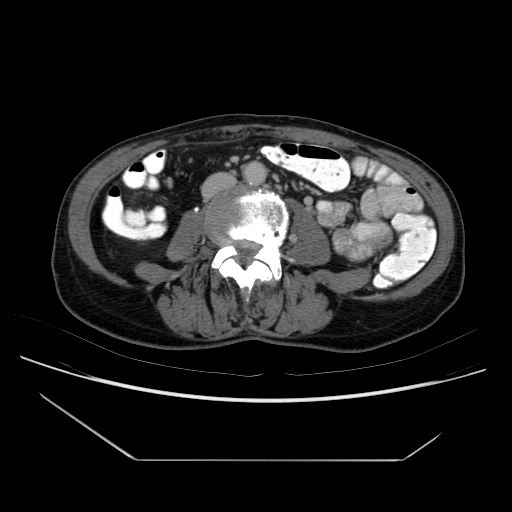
Axial slice of a contrast-enhanced CT, soft-tissue window (W 450, L 110).
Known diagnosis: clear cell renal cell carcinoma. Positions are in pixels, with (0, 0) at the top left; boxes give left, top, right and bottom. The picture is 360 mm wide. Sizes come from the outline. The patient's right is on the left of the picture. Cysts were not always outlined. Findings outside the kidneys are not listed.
The right kidney is seen (8 × 4 mm); <box>133 209 143 214</box>.